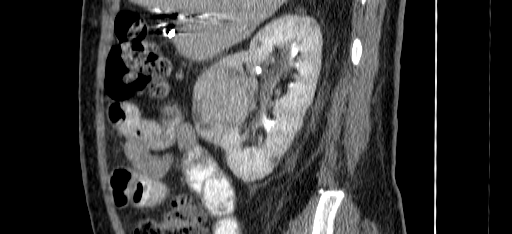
Sagittal reformat of a contrast-enhanced CT, soft-tissue window (W 360, L 60).
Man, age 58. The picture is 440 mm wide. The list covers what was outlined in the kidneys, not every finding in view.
Right renal mass: 7.4 × 5.3 cm, about 90 HU. The picture shows the outer part of the right renal cyst (no. 1), 0.6 cm in long axis. The picture shows the right kidney. A right renal cyst (no. 2) is seen (1.0 × 0.8 cm).